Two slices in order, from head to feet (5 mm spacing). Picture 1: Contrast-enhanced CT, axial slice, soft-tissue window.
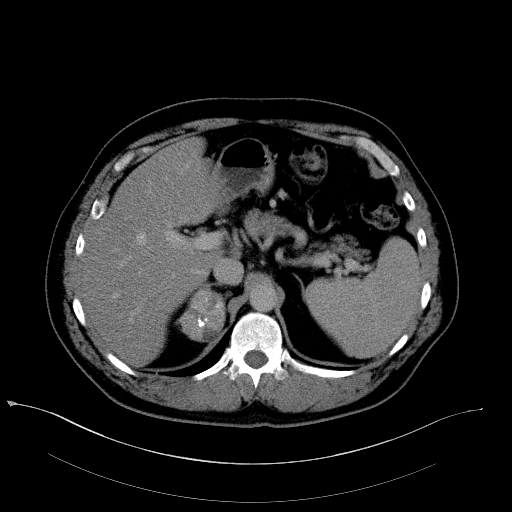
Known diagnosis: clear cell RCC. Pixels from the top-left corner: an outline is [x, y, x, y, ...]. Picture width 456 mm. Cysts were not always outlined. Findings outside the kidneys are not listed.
FINDINGS: The picture shows a right renal mass, 4.9 × 4.0 cm; outline [201, 288, 221, 293, 225, 303, 226, 314, 220, 336, 209, 342, 189, 338, 180, 330, 178, 321, 190, 297].
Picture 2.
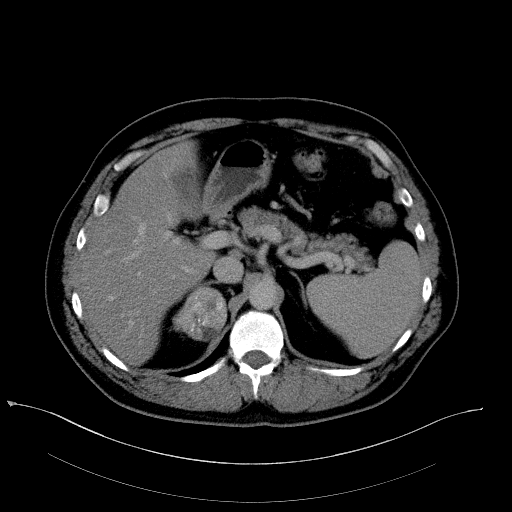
FINDINGS: Right renal mass: 5.3 × 4.6 cm; outline [199, 286, 209, 286, 220, 291, 226, 303, 226, 321, 219, 336, 208, 341, 196, 340, 175, 330, 173, 323, 174, 315, 182, 306, 186, 297].